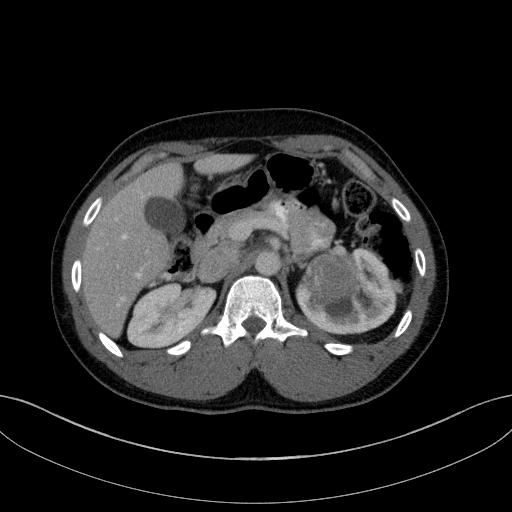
Picture 1: Axial slice of a contrast-enhanced CT (venous phase), soft-tissue window, mean of 3 thin slices.
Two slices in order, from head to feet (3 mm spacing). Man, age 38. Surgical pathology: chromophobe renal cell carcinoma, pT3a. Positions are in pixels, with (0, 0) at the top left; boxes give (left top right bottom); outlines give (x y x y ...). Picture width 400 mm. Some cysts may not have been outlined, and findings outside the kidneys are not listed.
The right kidney is seen (7.8 × 4.5 cm); outline (175 283 180 285 181 290 189 293 198 286 208 287 215 291 215 298 202 322 178 341 164 347 140 347 133 345 128 339 127 330 133 317 134 306 149 292). The picture shows a left renal mass, 4.6 × 4.0 cm; outline (325 252 340 253 347 252 352 256 356 266 354 286 348 298 341 298 326 304 320 303 314 299 302 282 310 261 315 256). Left kidney: outline (355 249 373 252 386 266 395 281 396 305 392 316 372 329 350 334 331 333 311 323 302 312 296 297 296 289 301 279 314 299 325 305 331 303 331 308 336 311 343 310 348 305 348 299 355 287 357 265 348 252). The edge of the left renal cyst is seen (0.6 × 0.5 cm); box (364 299 371 305).
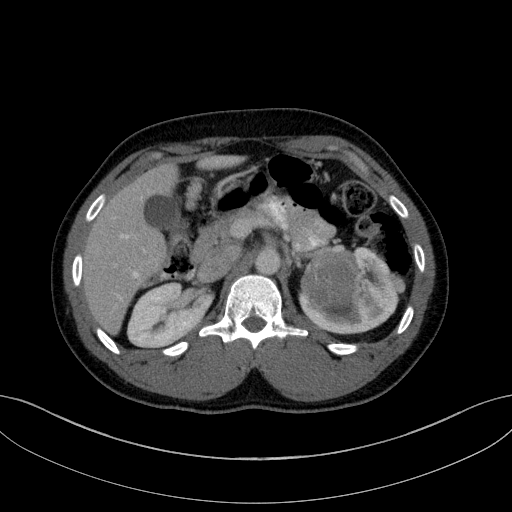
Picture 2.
Right kidney: 7.5 cm in long axis; outline (175 282 180 283 182 292 189 294 191 300 202 292 213 295 201 321 171 344 162 347 140 347 130 341 127 329 133 307 150 290). The picture shows a left renal mass, 5.0 × 4.7 cm; outline (331 249 337 252 346 250 352 253 359 274 358 286 351 304 324 308 309 299 302 291 301 276 315 252). The picture shows the left kidney, outline (360 247 367 248 383 259 395 276 397 301 395 311 383 323 358 333 341 334 319 327 303 312 299 299 300 290 308 299 324 309 352 304 360 274 352 252).